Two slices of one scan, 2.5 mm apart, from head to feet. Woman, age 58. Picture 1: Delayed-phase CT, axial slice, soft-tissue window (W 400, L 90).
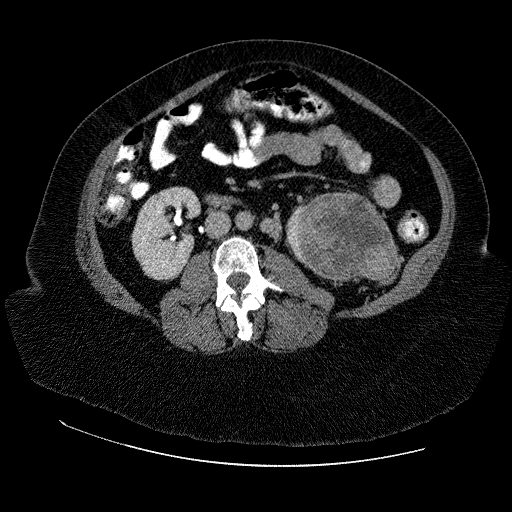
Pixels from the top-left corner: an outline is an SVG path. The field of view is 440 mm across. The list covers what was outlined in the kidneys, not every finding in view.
- Right kidney: 84 mm in long axis, about 155 HU; outline M186 188L194 192L200 205L199 215L191 219L185 216L186 209L181 210L183 221L189 224L188 231L194 238L192 250L177 276L160 280L148 277L134 256L131 236L137 216L149 196L165 189Z
- Left kidney: mean 130 HU; outline M299 206L291 232L294 249L302 263L294 257L286 242L285 228L292 212Z
- Left renal mass: 101 × 78 mm, averaging 65 HU; outline M350 191L366 197L386 222L401 256V263L396 269L394 277L383 281L361 277L357 280L336 281L315 274L300 259L293 241L292 225L300 206L314 197L327 193Z
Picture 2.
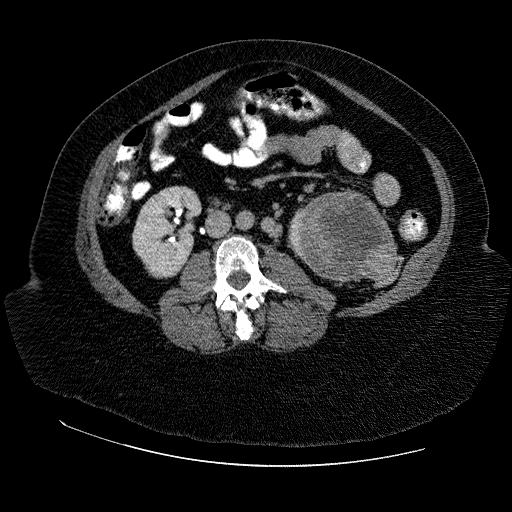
- Right kidney: 82 × 53 mm, mean 150 HU; outline M174 186L186 187L195 191L201 205L200 213L193 219L195 228L192 233V247L185 263L175 275L155 277L148 273L134 250L132 236L142 206L150 197L162 189Z
- Left kidney: outline M295 214L291 228V238L295 252L292 249L289 239L290 224Z
- Left renal mass: 101 mm in long axis, mean 65 HU; outline M350 189L368 196L385 218L396 244L398 260L394 277L383 281L362 277L358 281L353 279L341 282L315 274L299 257L294 247L292 228L297 211L312 198L329 192Z
The left renal mass proved to be renal cell carcinoma of the clear cell type.